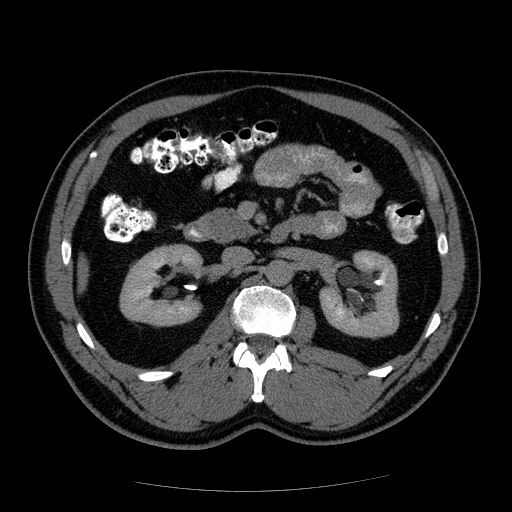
Picture 1: Axial slice of a contrast-enhanced CT (delayed phase), soft-tissue window.
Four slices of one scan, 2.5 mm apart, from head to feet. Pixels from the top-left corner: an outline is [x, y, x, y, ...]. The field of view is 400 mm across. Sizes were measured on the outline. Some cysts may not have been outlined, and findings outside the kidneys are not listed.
Right kidney: 78 × 64 mm; outline [175, 244, 187, 245, 201, 254, 203, 260, 203, 275, 197, 279, 192, 275, 177, 273, 164, 285, 155, 289, 152, 295, 154, 299, 162, 297, 165, 288, 174, 287, 177, 292, 173, 298, 182, 299, 188, 292, 183, 284, 195, 282, 197, 288, 193, 293, 203, 306, 198, 317, 186, 323, 155, 326, 130, 321, 122, 315, 119, 307, 119, 296, 125, 277, 134, 261, 157, 247]. The picture shows the left kidney, 71 × 65 mm; outline [365, 250, 387, 256, 396, 268, 398, 325, 392, 334, 374, 339, 351, 336, 331, 326, 325, 318, 319, 298, 320, 289, 334, 277, 343, 298, 346, 299, 347, 286, 339, 282, 338, 276, 347, 270, 358, 273, 352, 264, 355, 252].
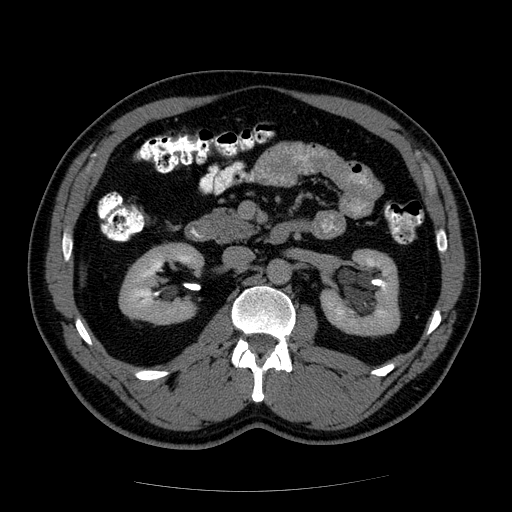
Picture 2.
The picture shows the right kidney (part 1 of 2), 78 × 63 mm; outline [180, 242, 192, 246, 203, 254, 204, 267, 199, 277, 177, 262, 175, 264, 178, 270, 170, 269, 165, 262, 163, 272, 157, 274, 168, 279, 159, 287, 175, 286, 177, 296, 182, 298, 189, 294, 195, 300, 197, 309, 191, 318, 179, 323, 155, 324, 133, 320, 121, 311, 118, 298, 123, 280, 130, 266, 145, 252, 162, 244]. The right kidney (part 2 of 2) is seen (14 × 8 mm); outline [185, 281, 198, 282, 198, 290, 190, 291, 183, 288, 182, 283]. The left kidney is seen (71 × 65 mm); outline [369, 249, 383, 252, 396, 265, 400, 320, 396, 330, 392, 333, 376, 336, 349, 334, 330, 323, 325, 316, 320, 295, 325, 287, 333, 282, 338, 287, 340, 295, 345, 297, 340, 276, 347, 270, 359, 273, 359, 270, 350, 264, 352, 253, 356, 250].
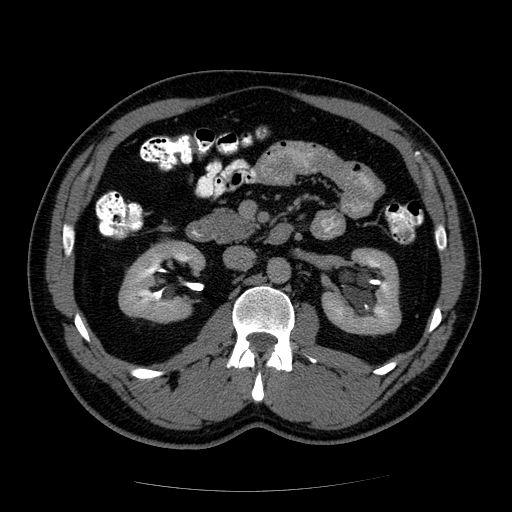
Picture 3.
The right kidney (part 1 of 2) is seen (78 × 62 mm); outline [175, 240, 191, 244, 203, 254, 205, 264, 198, 276, 192, 275, 188, 265, 181, 265, 174, 260, 173, 269, 165, 262, 161, 264, 168, 272, 160, 275, 166, 284, 173, 285, 175, 294, 185, 295, 193, 300, 189, 316, 169, 323, 156, 323, 130, 317, 120, 309, 118, 293, 125, 273, 133, 261, 152, 246, 163, 248]. The right kidney (part 2 of 2) is seen; outline [178, 276, 187, 281, 199, 282, 196, 291, 179, 285]. The outer part of the mass in the right kidney is seen (14 mm in long axis); outline [164, 237, 167, 237, 171, 240, 171, 243, 163, 247, 155, 246]. The picture shows the left kidney, 71 × 65 mm; outline [370, 248, 385, 252, 396, 264, 401, 317, 394, 331, 375, 335, 350, 333, 331, 323, 325, 315, 321, 299, 325, 289, 333, 284, 341, 291, 341, 275, 347, 271, 354, 277, 360, 271, 357, 263, 349, 265, 351, 252, 356, 249].
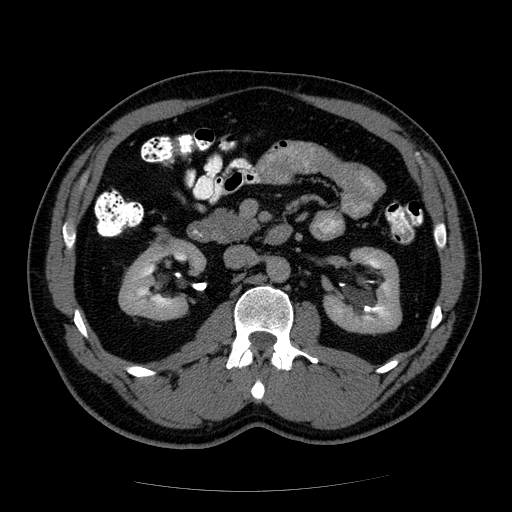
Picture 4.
The picture shows the right kidney (part 1 of 2), outline [175, 238, 193, 244, 202, 252, 205, 265, 204, 271, 197, 276, 188, 274, 187, 263, 181, 263, 173, 258, 170, 268, 165, 267, 161, 262, 156, 272, 161, 272, 167, 276, 166, 283, 162, 285, 163, 291, 173, 295, 182, 293, 189, 298, 188, 311, 186, 315, 167, 321, 156, 321, 129, 315, 121, 309, 118, 295, 125, 270, 142, 252, 149, 248, 157, 253, 170, 252]. Right kidney (part 2 of 2): outline [177, 271, 180, 272, 183, 278, 188, 281, 199, 283, 195, 289, 188, 285, 180, 287, 177, 283, 174, 273]. A mass in the right kidney is seen (20 × 18 mm); outline [165, 230, 174, 238, 172, 248, 170, 251, 156, 252, 151, 249, 151, 243, 155, 240, 158, 231]. The left kidney is seen (71 × 65 mm); outline [353, 249, 378, 249, 389, 253, 396, 262, 401, 320, 393, 330, 375, 334, 350, 332, 334, 323, 325, 313, 323, 298, 333, 287, 341, 291, 340, 282, 364, 291, 364, 287, 357, 282, 357, 275, 373, 280, 377, 278, 375, 273, 359, 264, 349, 266, 349, 254].
Pathology of the mass in the right kidney: renal cell carcinoma of the clear cell type.